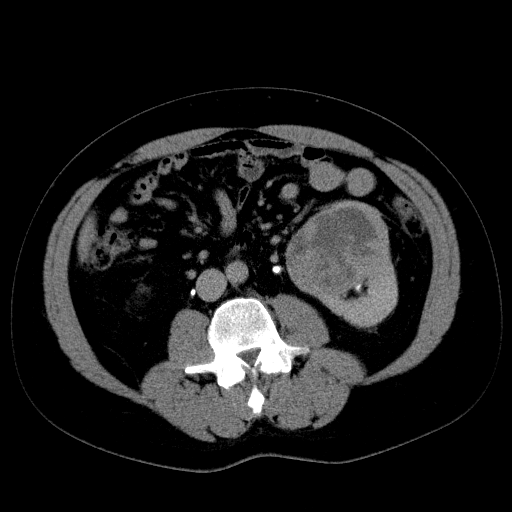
Picture 1: Contrast-enhanced CT (delayed phase), axial slice, soft-tissue window.
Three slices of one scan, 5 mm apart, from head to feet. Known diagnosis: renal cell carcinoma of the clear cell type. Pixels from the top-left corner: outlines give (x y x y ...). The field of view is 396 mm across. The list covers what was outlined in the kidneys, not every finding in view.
FINDINGS:
1. Left renal mass: 87 × 68 mm; outline (341 200 358 201 376 208 388 229 391 260 386 271 334 298 318 299 304 293 293 283 287 271 285 252 292 236 308 217 321 208).
2. Left kidney: outline (391 262 393 264 398 285 398 301 394 310 374 326 366 328 354 326 336 315 319 300 338 298 348 292 348 296 354 296 356 294 352 289 370 278 382 274).
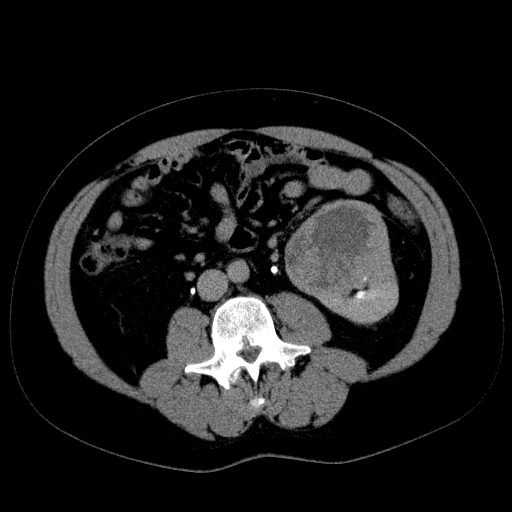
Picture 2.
FINDINGS:
1. A left renal mass is seen (88 mm in long axis); outline (340 199 357 200 372 205 381 213 387 229 391 255 390 270 383 276 338 297 317 299 294 285 285 269 285 246 301 223 320 206).
2. The picture shows the left kidney, outline (392 263 399 288 398 303 380 320 370 325 357 324 319 301 351 292 352 294 356 292 354 289 384 276).
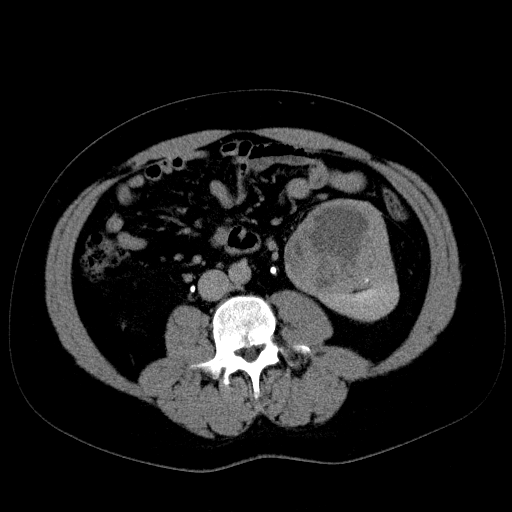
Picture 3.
FINDINGS:
1. The picture shows a left renal mass, 88 × 76 mm; outline (336 199 367 201 380 211 385 224 393 263 381 280 363 288 322 299 297 288 285 271 284 249 308 211).
2. The left kidney is seen; outline (394 266 399 300 390 313 370 322 355 320 338 313 318 299 344 296 377 282).